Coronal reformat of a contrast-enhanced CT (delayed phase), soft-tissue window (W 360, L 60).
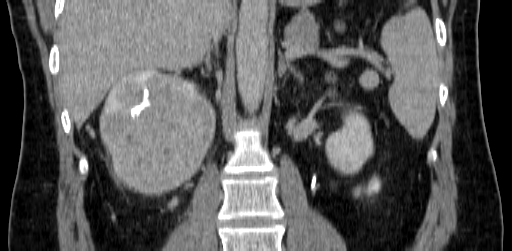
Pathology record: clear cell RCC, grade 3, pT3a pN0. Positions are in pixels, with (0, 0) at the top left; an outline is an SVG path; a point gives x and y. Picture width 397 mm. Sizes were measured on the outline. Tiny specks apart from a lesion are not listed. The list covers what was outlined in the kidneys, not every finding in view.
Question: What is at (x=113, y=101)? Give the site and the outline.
Answer: Right kidney, averaging 125 HU; outline M144 68L162 72L146 79L124 84L118 94L115 108L101 114L109 91L120 78Z.
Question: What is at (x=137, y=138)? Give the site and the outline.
Answer: Region outlined for the tumor in the right kidney; outline M155 74H177L191 81L198 92L210 102L215 113L214 134L202 163L190 179L161 195H144L134 192L115 176L111 155L101 137L100 119L104 113L115 108L118 94L125 84L146 80Z.
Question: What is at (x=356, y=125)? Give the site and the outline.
Answer: Left kidney, 5.1 cm in long axis, about 120 HU; outline M355 109L368 122L372 150L359 169L353 173H344L331 163L326 143L341 127L345 113Z.